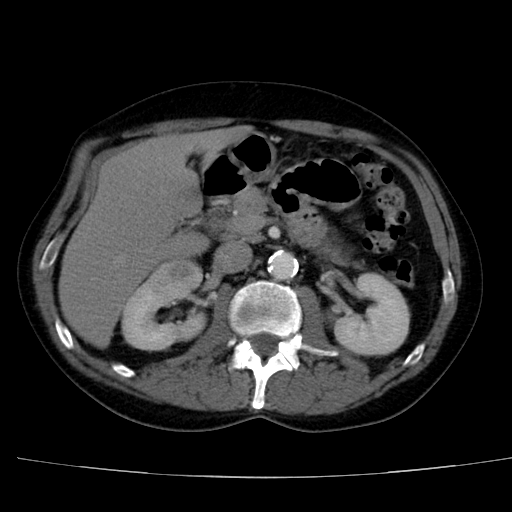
Picture 1: Axial slice of a contrast-enhanced CT, soft-tissue window (W 450, L 110).
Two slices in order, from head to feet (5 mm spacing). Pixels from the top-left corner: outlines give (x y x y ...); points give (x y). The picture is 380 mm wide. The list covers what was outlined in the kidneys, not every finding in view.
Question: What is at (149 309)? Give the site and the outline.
Answer: Right kidney, 7.9 cm in long axis; outline (163 263 161 266 170 281 186 287 195 276 197 264 202 271 202 295 206 300 206 322 202 332 165 350 148 351 126 344 121 334 120 321 129 295).
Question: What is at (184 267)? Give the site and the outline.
Answer: Outer part of the region outlined for the tumor in the right kidney; outline (178 258 190 259 195 262 197 267 194 276 191 279 188 285 186 286 179 283 174 283 170 281 162 266 164 262).
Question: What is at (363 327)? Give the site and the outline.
Answer: Left kidney, 6.4 × 5.9 cm; outline (364 272 381 274 397 285 409 308 409 331 404 342 396 350 385 355 360 355 344 348 336 340 329 319 331 307 340 298 355 312 363 313 369 300 358 300 347 289 354 278).
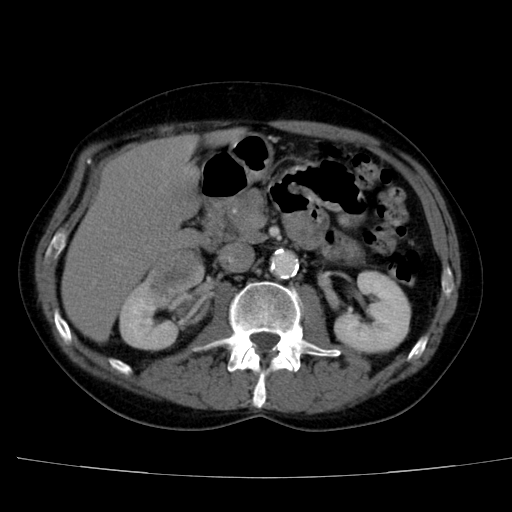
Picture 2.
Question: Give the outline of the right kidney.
Answer: Outline (149 271 153 294 169 300 181 296 198 282 203 274 202 284 206 295 203 316 196 325 180 332 171 347 151 351 135 348 122 341 118 326 121 306 131 290).
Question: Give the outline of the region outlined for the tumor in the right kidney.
Answer: Outline (182 250 199 253 203 272 198 282 180 296 170 299 153 294 150 286 151 270 159 259).
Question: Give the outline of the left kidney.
Answer: Outline (364 270 378 271 396 282 411 307 409 330 398 346 383 353 359 352 339 342 334 332 341 301 351 304 355 312 365 317 358 301 353 296 348 297 347 290 357 274), 6.4 × 6.0 cm.